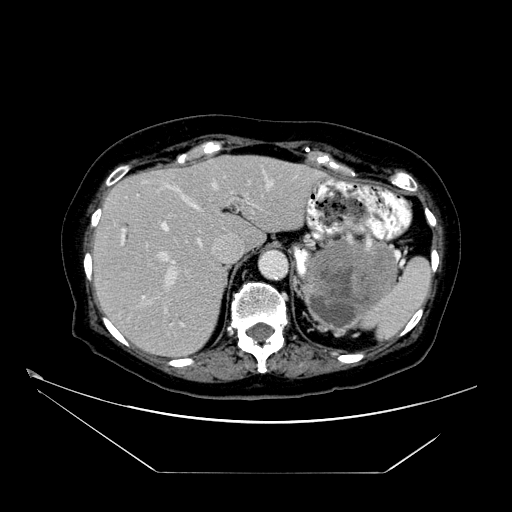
Picture 1: Axial slice of a contrast-enhanced CT, soft-tissue window (W 300, L 70).
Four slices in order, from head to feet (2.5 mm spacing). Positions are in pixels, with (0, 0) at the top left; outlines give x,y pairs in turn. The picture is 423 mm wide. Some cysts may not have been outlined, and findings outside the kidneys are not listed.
The region outlined for the mass in the left kidney is seen; outline (330,240,378,242,386,250,393,264,394,280,379,300,364,311,354,328,343,334,334,334,311,317,304,300,301,285,309,261,314,252).
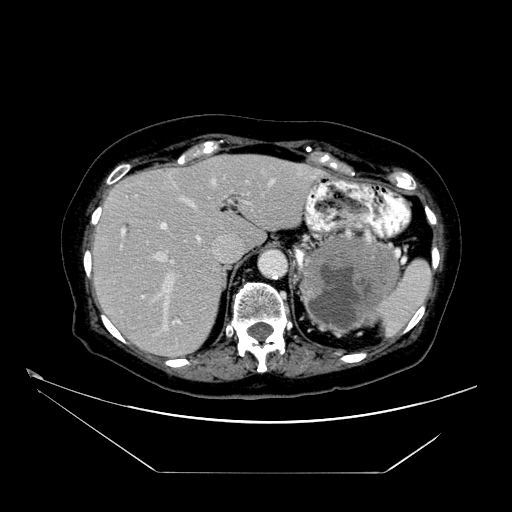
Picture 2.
The region outlined for the mass in the left kidney is seen; outline (366,233,385,246,397,266,398,276,392,289,370,312,362,326,337,336,329,329,321,329,310,319,301,300,299,285,308,253,330,234).
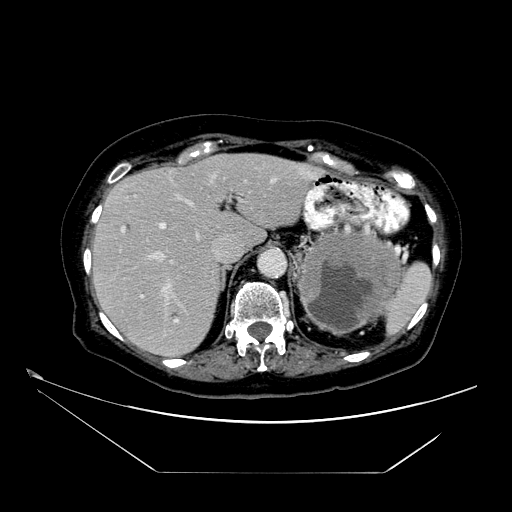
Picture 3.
Region outlined for the mass in the left kidney: outline (361,227,373,232,386,244,398,263,400,276,379,315,357,329,336,335,320,329,307,317,297,283,301,277,304,255,320,233,334,229).
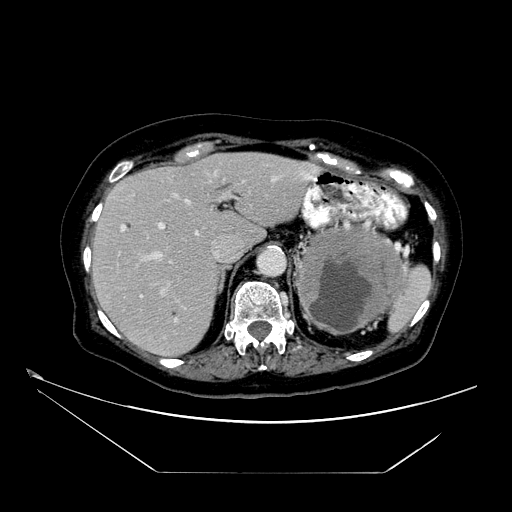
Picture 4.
Region outlined for the mass in the left kidney: outline (337,223,362,223,384,236,397,256,402,272,401,282,387,310,359,329,335,335,305,319,294,281,299,274,303,252,312,234).
Tissue diagnosis of the mass in the left kidney: clear cell RCC.